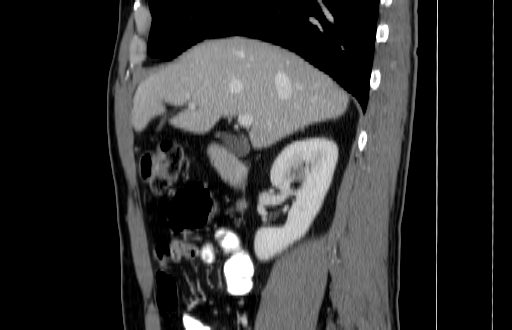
Sagittal reformat of a contrast-enhanced CT, soft-tissue window.
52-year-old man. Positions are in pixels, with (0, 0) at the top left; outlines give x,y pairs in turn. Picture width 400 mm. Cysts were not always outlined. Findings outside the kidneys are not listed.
- Right kidney: outline (303,138,330,138,338,147,338,159,320,210,303,236,274,258,261,261,253,249,254,234,258,228,283,223,287,216,282,209,291,202,290,199,285,200,278,194,270,181,270,170,277,155,292,141)